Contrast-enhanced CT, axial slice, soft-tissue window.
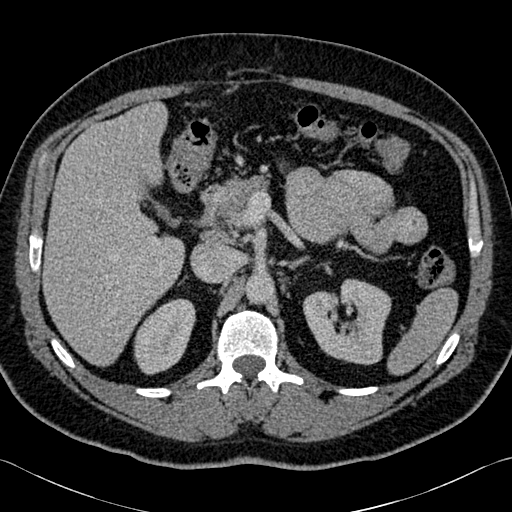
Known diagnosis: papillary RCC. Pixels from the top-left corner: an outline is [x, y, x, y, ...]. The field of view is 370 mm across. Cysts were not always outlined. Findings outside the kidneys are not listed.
| Finding | Details | Position |
|---|---|---|
| Right kidney | 6.2 × 3.7 cm | outline [177, 299, 188, 300, 193, 305, 195, 319, 183, 355, 163, 371, 153, 374, 142, 372, 135, 355, 138, 329, 149, 315, 163, 304] |
| Left kidney | 7.0 cm in long axis | outline [348, 279, 371, 284, 385, 292, 390, 299, 390, 307, 382, 330, 380, 360, 368, 364, 333, 357, 321, 350, 305, 318, 303, 303, 305, 297, 316, 292, 338, 295, 342, 283] |